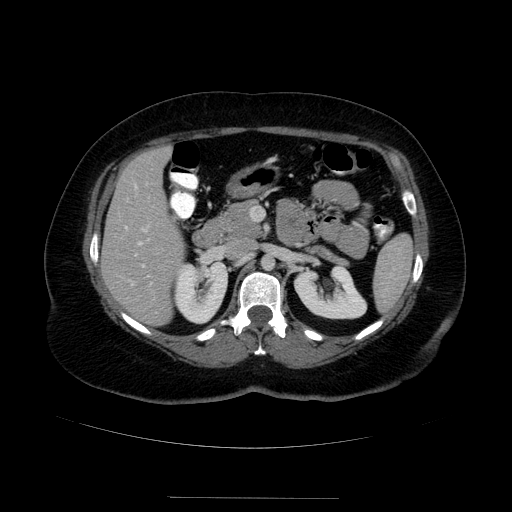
Axial slice of a contrast-enhanced CT, soft-tissue window (W 450, L 110).
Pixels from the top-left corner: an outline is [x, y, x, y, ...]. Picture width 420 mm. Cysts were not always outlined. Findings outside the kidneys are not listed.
[{"finding": "right kidney", "details": "56 mm in long axis", "outline": "[221, 262, 226, 267, 228, 281, 218, 310, 205, 323, 189, 321, 178, 310, 174, 297, 179, 269, 185, 263, 208, 265]"}, {"finding": "left kidney", "details": "66 mm in long axis", "outline": "[334, 266, 343, 267, 366, 302, 366, 311, 354, 318, 328, 318, 314, 314, 296, 293, 294, 278, 306, 269, 312, 270, 318, 275, 320, 288, 330, 292, 333, 289, 326, 290, 324, 280, 331, 281, 330, 272]"}]